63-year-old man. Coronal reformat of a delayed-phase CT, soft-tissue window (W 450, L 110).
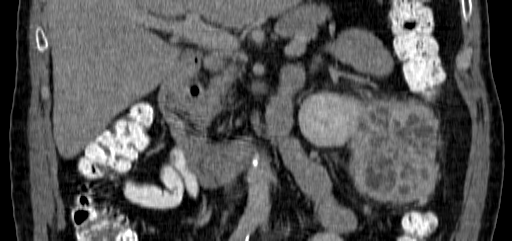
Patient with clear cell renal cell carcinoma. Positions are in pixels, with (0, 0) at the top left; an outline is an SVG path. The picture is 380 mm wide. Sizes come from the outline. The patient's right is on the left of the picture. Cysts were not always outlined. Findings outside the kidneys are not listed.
FINDINGS:
1. The picture shows the left kidney, 50 × 44 mm, averaging 155 HU; outline M317 91H333L354 95L360 100L345 143L319 147L306 139L299 127L298 114L307 95Z.
2. Tumor in the left kidney: 90 × 77 mm, averaging 80 HU; outline M386 97L405 99L414 97L433 109L439 119L441 140L436 152V160L439 164L440 177L430 199L421 206H415L412 202L404 204L378 202L358 191L350 175L351 153L346 143L353 117L362 101Z.